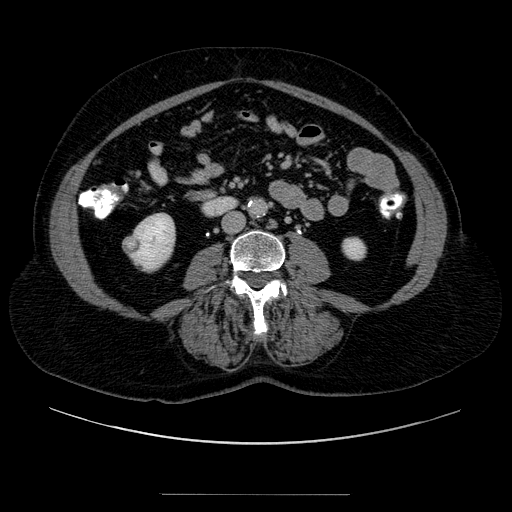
Picture 1: Axial slice of a delayed-phase CT, soft-tissue window (W 400, L 90).
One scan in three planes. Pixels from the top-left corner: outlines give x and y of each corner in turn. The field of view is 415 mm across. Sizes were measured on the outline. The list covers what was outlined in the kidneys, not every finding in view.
A tumor in the lower pole of the right kidney is seen (1.6 × 1.5 cm); <outline>130 235 139 239 140 246 136 252 126 253 122 248 122 242 126 236</outline>. Right kidney: 5.1 cm in long axis; <outline>165 213 172 217 175 228 173 251 164 266 147 273 133 266 128 255 137 252 141 245 139 239 131 234 145 217</outline>. The left kidney is seen (2.4 × 1.9 cm); <outline>354 236 363 240 366 248 365 258 356 261 346 258 341 250 341 242 343 239</outline>.
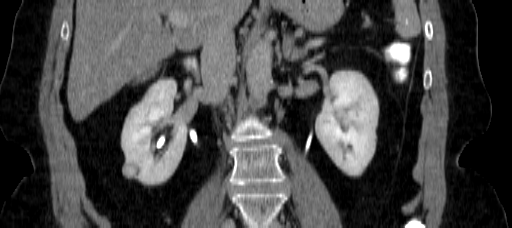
Picture 2: Coronal reformat of a contrast-enhanced CT (delayed phase), soft-tissue window.
The picture shows a tumor in the lower pole of the right kidney, 1.6 × 1.5 cm; <outline>132 160 140 166 140 173 135 178 128 178 122 174 122 167 123 164</outline>. The picture shows the right kidney, 9.1 × 5.4 cm; <outline>161 77 171 77 177 83 179 97 174 102 174 109 180 108 188 121 188 134 181 159 173 174 162 184 148 186 137 180 141 174 138 164 132 160 125 162 120 145 121 130 128 110 140 100 148 86</outline>. Left kidney: 9.0 × 5.2 cm; <outline>342 68 365 74 376 93 379 108 375 153 365 172 355 178 344 174 335 165 316 138 316 115 324 98 323 86 333 71</outline>.
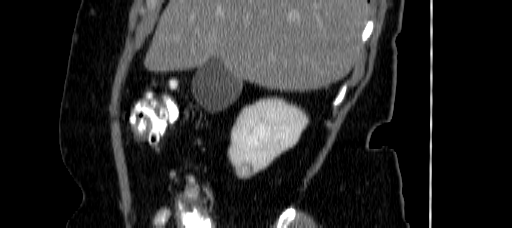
Picture 3: Sagittal reformat of a contrast-enhanced CT (delayed phase), soft-tissue window.
Tumor in the lower pole of the right kidney: 1.6 cm in long axis; <outline>244 160 252 164 253 173 248 178 241 178 236 174 235 167</outline>. The right kidney is seen (7.6 × 5.0 cm); <outline>266 96 279 96 299 105 307 113 308 125 293 147 255 174 252 164 244 160 235 166 234 171 227 155 230 130 245 105</outline>.
Over the whole scan the tumor in the lower pole of the right kidney measures 1.6 × 1.5 × 1.5 cm (long axis, short axis, height), about 1.9 mL. Pathologic stage pT1a, which fits its size.
Pathology of the tumor in the lower pole of the right kidney: renal cell carcinoma of the clear cell type.